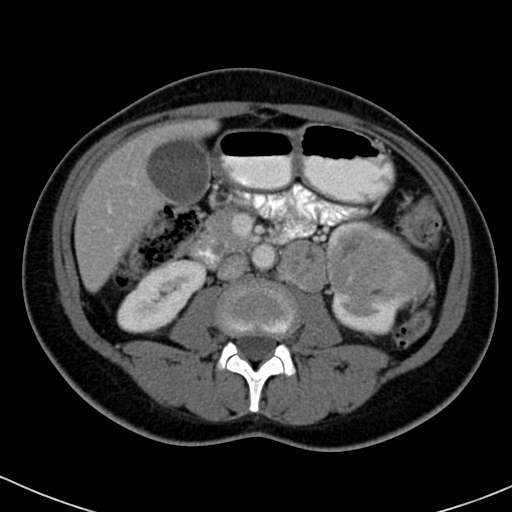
TECHNIQUE: Axial slice of a venous-phase CT, soft-tissue window (W 450, L 110).
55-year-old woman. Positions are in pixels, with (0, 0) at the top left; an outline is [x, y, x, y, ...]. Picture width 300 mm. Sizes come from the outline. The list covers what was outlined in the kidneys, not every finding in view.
FINDINGS:
1. The right kidney is seen (6.1 × 3.1 cm); outline [189, 260, 204, 266, 204, 283, 168, 324, 152, 332, 128, 332, 120, 328, 116, 319, 120, 304, 148, 272, 169, 261].
2. Left kidney (part 1 of 2): outline [347, 223, 365, 223, 366, 225, 353, 225, 340, 235, 333, 245, 328, 248, 330, 235, 338, 226].
3. Left kidney (part 2 of 2): outline [333, 290, 357, 307, 370, 308, 377, 304, 393, 303, 402, 307, 397, 312, 391, 330, 388, 333, 377, 335, 345, 327, 335, 318, 331, 310].
4. A tumor in the left kidney is seen (6.6 × 5.0 cm); outline [367, 221, 378, 221, 381, 227, 401, 239, 425, 261, 433, 278, 433, 289, 421, 300, 405, 306, 392, 302, 369, 307, 353, 305, 331, 287, 328, 249, 340, 235, 353, 226, 366, 226].
IMPRESSION: The tumor in the left kidney proved to be papillary RCC.